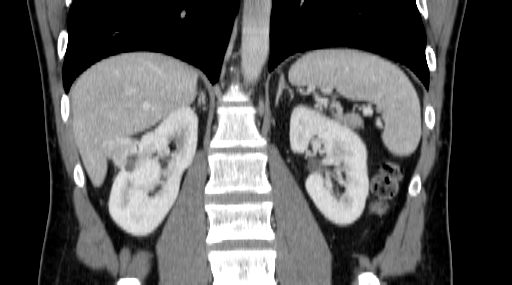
Coronal reformat of a contrast-enhanced CT, soft-tissue window (W 360, L 60).
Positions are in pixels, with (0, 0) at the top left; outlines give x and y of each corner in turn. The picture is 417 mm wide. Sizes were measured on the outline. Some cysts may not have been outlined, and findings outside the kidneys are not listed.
The picture shows the region outlined for the mass in the right kidney, <outline>116 135 120 138 136 138 139 140 144 150 144 154 140 161 137 163 134 170 126 171 119 166 113 164 102 151 100 146 105 138</outline>. The right kidney is seen; <outline>180 107 190 107 198 121 196 149 191 164 183 172 175 201 156 229 147 235 130 235 114 223 109 212 109 196 114 178 120 170 118 166 126 172 134 170 145 154 138 138 155 127 172 111</outline>. Left kidney: 10.7 × 5.4 cm; <outline>300 104 311 107 352 129 366 147 367 194 360 217 346 226 339 226 323 216 307 192 305 181 310 172 316 167 320 154 311 152 310 147 304 152 294 152 291 149 290 117 294 108</outline>.
The mass in the right kidney proved to be renal cell carcinoma of the clear cell type.